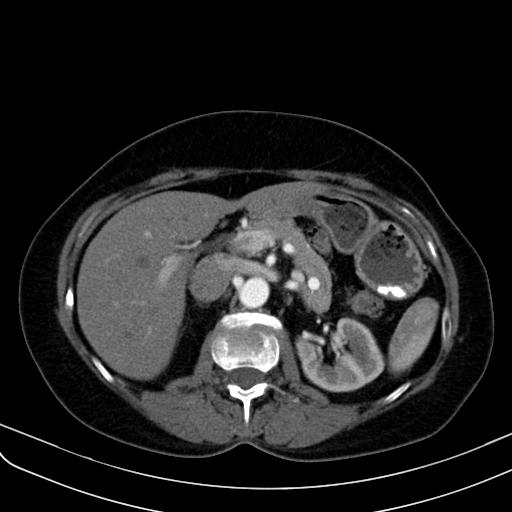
Picture 1: Axial slice of an arterial-phase CT, soft-tissue window (W 450, L 110).
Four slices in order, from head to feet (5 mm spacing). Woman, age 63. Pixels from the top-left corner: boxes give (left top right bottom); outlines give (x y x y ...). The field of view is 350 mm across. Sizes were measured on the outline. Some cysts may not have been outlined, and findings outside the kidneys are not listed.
FINDINGS: The picture shows the left kidney, 6.3 × 5.3 cm; outline (352 318 371 332 382 354 383 369 373 381 356 390 325 390 305 376 295 341 305 331 320 336 324 329 335 330 339 319).
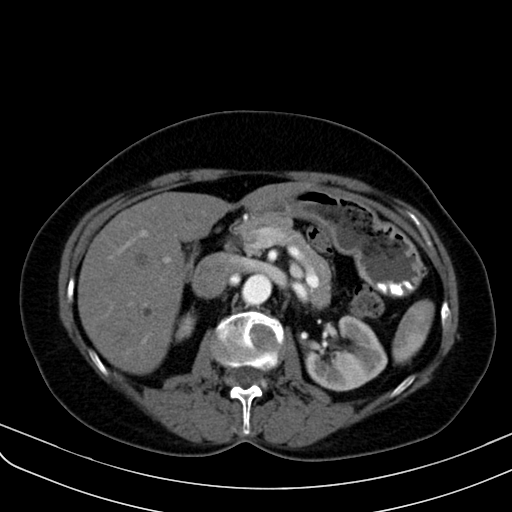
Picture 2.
FINDINGS:
1. The picture shows the right kidney, 2.2 × 1.1 cm; outline (192 312 195 317 195 321 191 334 188 337 178 340 175 338 175 332 178 328 179 320 185 314).
2. Left kidney: 5.8 × 5.3 cm; outline (350 315 371 327 385 352 386 363 372 380 351 390 331 390 309 375 304 347 310 340 320 341 325 328 337 327 341 316).
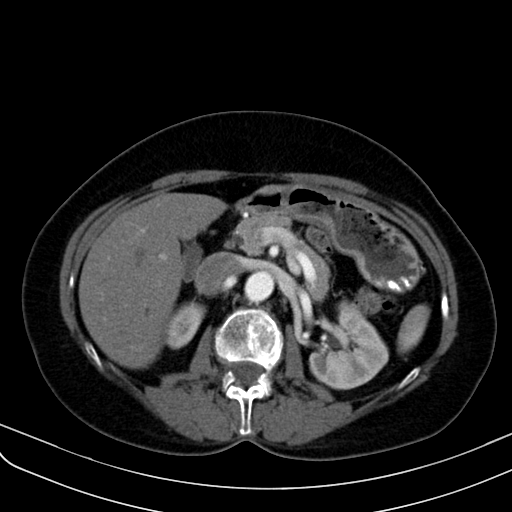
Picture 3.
FINDINGS:
1. The picture shows the right kidney, 3.8 cm in long axis; outline (195 301 203 304 206 312 193 338 180 348 174 349 166 345 166 330 175 310 185 302).
2. The picture shows the left kidney, 5.5 cm in long axis; outline (362 316 368 320 387 348 388 358 382 368 370 381 350 388 335 388 319 381 310 371 309 356 325 329 338 320 343 326 357 323).
3. The picture shows the outer part of the tumor in the middle part of the left kidney, 1.9 cm in long axis; outline (342 299 347 299 356 306 361 316 357 322 347 325 342 325 338 318 337 306).
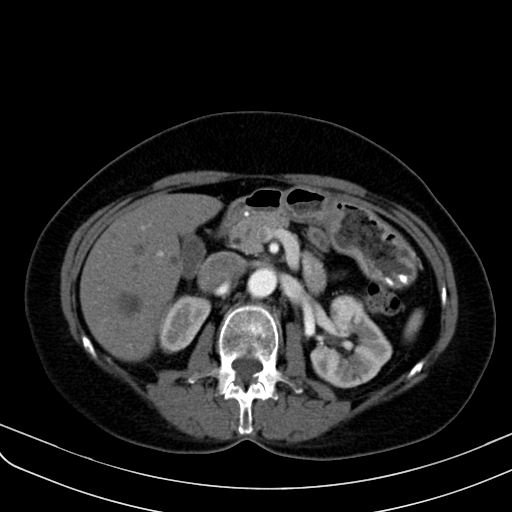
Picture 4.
FINDINGS:
1. The edge of the cyst in the upper pole of the right kidney is seen (0.8 × 0.8 cm); box (125 299 136 309).
2. Right kidney: 4.7 cm in long axis; outline (184 295 207 299 210 302 210 312 188 346 171 352 162 350 159 344 158 331 160 320 175 299).
3. The picture shows a tumor in the middle part of the left kidney, 2.7 cm in long axis; outline (341 295 351 295 357 298 363 307 365 315 363 324 357 329 348 332 338 331 333 324 330 315 331 302 336 296).
4. Left kidney: 5.7 × 4.6 cm; outline (366 315 390 343 390 358 371 380 356 386 340 387 321 379 310 359 317 338 331 320 338 331 348 333 363 324).
IMPRESSION: Tissue diagnosis of the tumor in the middle part of the left kidney: renal cell carcinoma of the clear cell type.